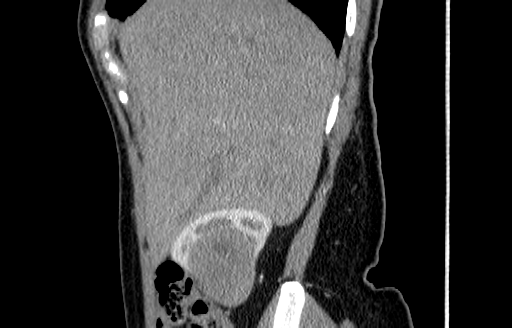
Sagittal reformat of an arterial-phase CT, soft-tissue window (W 350, L 50).
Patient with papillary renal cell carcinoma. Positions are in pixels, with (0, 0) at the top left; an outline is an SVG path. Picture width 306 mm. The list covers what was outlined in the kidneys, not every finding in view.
- Right kidney: about 130 HU; outline M218 209H255L270 219L271 231L257 256L250 236L234 227L229 220H214L188 247L187 265L192 276L184 273L171 258L173 239L183 226L198 215Z
- Mass in the lower pole of the right kidney: 53 × 41 mm, averaging 55 HU; outline M213 221H229L233 227L250 236L254 245V283L250 294L237 306H223L205 294L189 270V247Z